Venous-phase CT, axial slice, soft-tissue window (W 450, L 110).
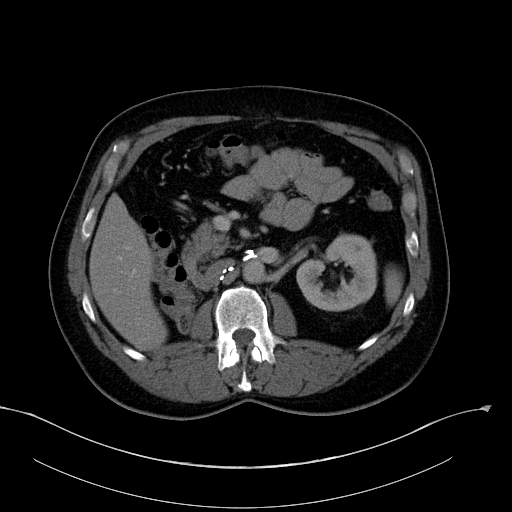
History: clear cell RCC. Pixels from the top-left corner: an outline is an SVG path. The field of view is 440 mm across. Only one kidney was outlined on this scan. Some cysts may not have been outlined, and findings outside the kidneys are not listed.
- Left kidney: 74 × 62 mm; outline M341 234L364 237L371 244L376 264V285L373 294L365 302L341 311H327L312 305L299 289L296 279L299 265L307 259L319 257L328 244Z